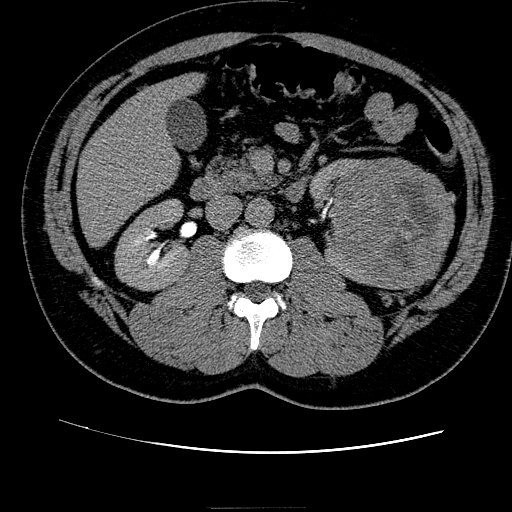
Axial slice of a delayed-phase CT, soft-tissue window (W 300, L 70), mean of 5 thin slices.
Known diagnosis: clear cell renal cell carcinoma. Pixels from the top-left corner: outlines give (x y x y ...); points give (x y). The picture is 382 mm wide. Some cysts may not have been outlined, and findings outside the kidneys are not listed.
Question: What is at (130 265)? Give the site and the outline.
Answer: Right kidney, 7.4 × 5.5 cm, averaging 90 HU; outline (168 199 177 199 183 208 181 219 171 229 155 229 156 239 161 242 179 237 182 225 183 243 190 255 183 274 172 283 154 291 140 290 121 281 115 269 115 251 124 231 146 208).
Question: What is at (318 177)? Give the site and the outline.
Answer: Left kidney (part 1 of 2), about 75 HU; outline (359 159 336 180 329 217 320 220 310 192 313 176 336 160).
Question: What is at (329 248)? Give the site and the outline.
Answer: Left kidney (part 2 of 2); outline (325 232 329 232 332 248 339 262 356 281 338 271 327 262 325 256).
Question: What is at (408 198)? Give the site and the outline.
Answer: Tumor in the left kidney, 10.6 cm in long axis, averaging 50 HU; outline (401 157 435 174 445 190 454 196 453 232 434 278 415 290 383 289 358 282 339 262 333 248 330 209 336 180 360 160).